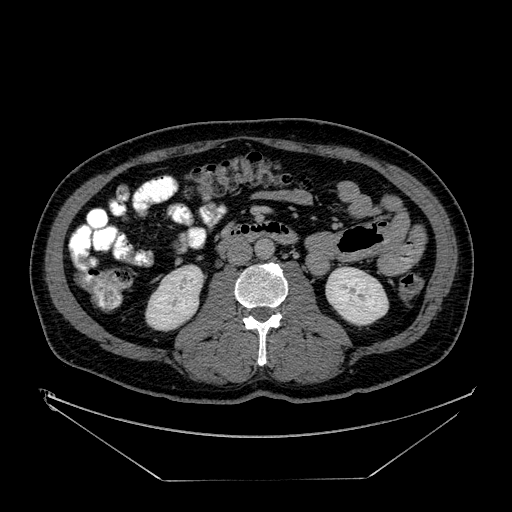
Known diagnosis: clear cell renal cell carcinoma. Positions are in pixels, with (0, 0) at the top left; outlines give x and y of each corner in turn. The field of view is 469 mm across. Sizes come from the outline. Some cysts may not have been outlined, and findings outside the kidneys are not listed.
The picture shows the right kidney, 71 mm in long axis, mean 170 HU; <outline>183 265 197 265 204 278 196 313 179 327 168 331 150 327 145 318 147 302 162 278</outline>. Left kidney: 64 × 48 mm, mean 180 HU; <outline>354 267 377 278 386 293 388 308 386 314 376 321 361 326 342 318 325 295 328 276 333 270</outline>.
Contrast-enhanced CT, axial slice, soft-tissue window (W 400, L 90).